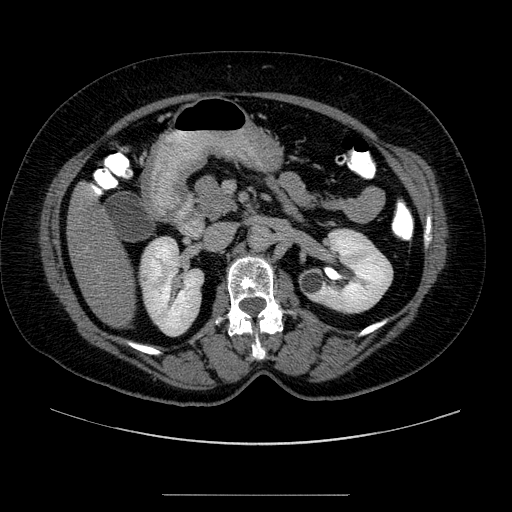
Delayed-phase CT, axial slice, soft-tissue window (W 400, L 90).
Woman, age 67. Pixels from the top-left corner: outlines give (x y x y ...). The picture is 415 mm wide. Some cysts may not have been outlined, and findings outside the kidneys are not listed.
- Right kidney: 83 × 53 mm; outline (160 236 174 238 180 252 189 254 191 267 199 268 204 273 198 314 191 327 177 336 167 336 152 322 143 303 138 278 144 248)
- Left renal cyst: 19 mm in long axis, about 5 HU; outline (311 272 315 272 320 274 323 279 321 288 319 291 314 292 304 291 301 285 304 274)
- Left kidney: 77 × 69 mm; outline (349 229 362 233 390 262 393 273 389 288 377 303 362 312 344 313 311 301 300 288 299 277 304 270 325 265 316 255 331 230)